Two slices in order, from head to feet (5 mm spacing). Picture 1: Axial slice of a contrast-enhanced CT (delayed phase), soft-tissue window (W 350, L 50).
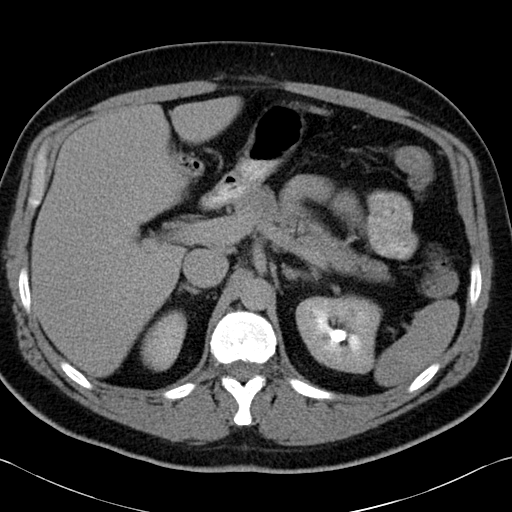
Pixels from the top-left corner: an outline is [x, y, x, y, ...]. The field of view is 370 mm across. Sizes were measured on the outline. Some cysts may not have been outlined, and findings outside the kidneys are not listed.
[{"finding": "right kidney", "details": "49 × 29 mm, about 75 HU", "outline": "[180, 309, 184, 313, 187, 324, 181, 349, 167, 369, 154, 371, 146, 367, 141, 359, 140, 348, 144, 334, 164, 313]"}, {"finding": "left kidney", "details": "71 × 59 mm", "outline": "[354, 295, 376, 303, 381, 309, 381, 317, 375, 335, 373, 368, 362, 374, 345, 372, 314, 359, 296, 322, 295, 312, 300, 301, 313, 296, 332, 298]"}]
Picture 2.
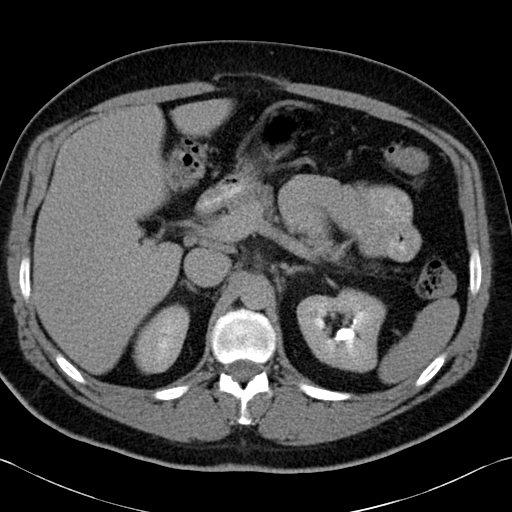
[{"finding": "right kidney", "details": "57 × 34 mm, averaging 85 HU", "outline": "[177, 303, 184, 306, 189, 314, 189, 322, 179, 355, 165, 371, 142, 373, 133, 356, 138, 330, 164, 307]"}, {"finding": "left kidney", "details": "72 × 60 mm, mean 105 HU", "outline": "[345, 288, 353, 288, 379, 299, 385, 307, 385, 313, 377, 336, 376, 366, 365, 372, 354, 372, 331, 366, 315, 357, 298, 323, 296, 310, 302, 299, 314, 295, 335, 297]"}]